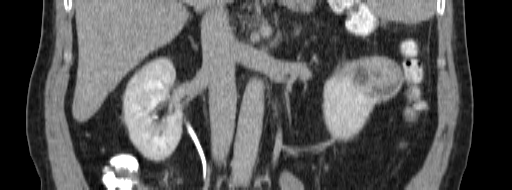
Coronal reformat of a delayed-phase CT, soft-tissue window (W 400, L 50).
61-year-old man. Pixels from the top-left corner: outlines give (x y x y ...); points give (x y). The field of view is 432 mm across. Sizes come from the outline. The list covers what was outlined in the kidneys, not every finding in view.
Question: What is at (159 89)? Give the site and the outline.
Answer: Right kidney, 9.0 × 5.4 cm; outline (165 56 171 59 175 69 185 120 178 144 170 156 156 162 142 156 132 144 122 119 122 99 124 89 134 71 151 59).
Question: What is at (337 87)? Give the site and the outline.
Answer: Left kidney, mean 130 HU; outline (353 59 355 61 350 68 350 82 362 94 380 102 355 138 336 141 331 138 323 121 324 83 340 63).
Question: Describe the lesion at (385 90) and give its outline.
Answer: Mass in the middle part of the left kidney, 4.6 × 3.6 cm, averaging 70 HU; outline (366 56 385 56 392 59 403 72 402 85 394 97 387 100 368 97 350 81 353 62).
Tissue diagnosis of the mass in the middle part of the left kidney: clear cell renal cell carcinoma.